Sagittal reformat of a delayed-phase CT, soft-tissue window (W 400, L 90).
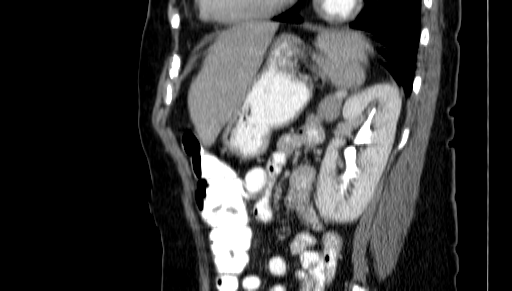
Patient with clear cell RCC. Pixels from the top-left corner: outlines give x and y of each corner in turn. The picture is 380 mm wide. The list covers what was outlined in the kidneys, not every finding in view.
FINDINGS: The picture shows the left kidney, 11.5 × 4.6 cm; <outline>377 83 394 83 401 98 392 147 372 197 355 221 325 221 315 203 316 187 328 143 344 122 345 103 349 97</outline>.